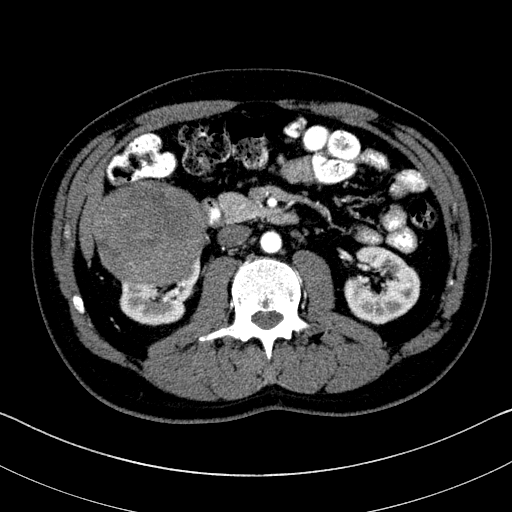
Picture 1: Contrast-enhanced CT (arterial phase), axial slice, soft-tissue window.
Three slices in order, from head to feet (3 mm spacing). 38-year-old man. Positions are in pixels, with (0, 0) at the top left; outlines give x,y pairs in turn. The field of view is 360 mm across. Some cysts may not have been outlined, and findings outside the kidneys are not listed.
Right renal mass: 8.3 × 7.5 cm; outline (142,181,159,181,188,192,196,199,206,216,208,240,189,276,164,287,139,286,120,281,102,266,93,233,93,217,104,196,110,192). The picture shows the right kidney, outline (198,260,198,277,191,295,184,302,183,313,179,319,167,323,147,324,136,321,124,313,119,303,122,283,139,287,166,287,167,291,189,276). The picture shows the left kidney, 5.5 cm in long axis; outline (370,246,384,248,401,257,416,272,419,283,418,297,412,307,403,314,380,323,356,316,344,294,344,285,351,277,362,277,365,285,375,294,386,289,389,274,359,260,356,255,362,248).
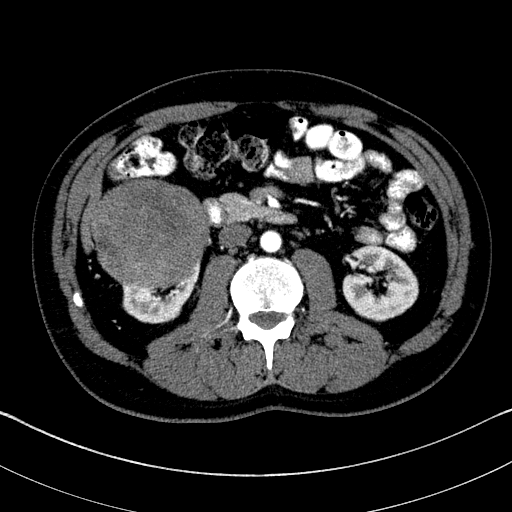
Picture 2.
Right renal mass: 8.6 × 7.8 cm; outline (145,179,160,180,185,188,197,197,207,215,209,242,189,277,164,288,147,288,120,284,102,269,95,248,91,214,103,194,119,184). The right kidney is seen; outline (199,263,197,279,189,298,174,319,157,323,144,322,130,315,124,308,123,286,147,289,169,287,162,291,158,290,158,293,163,296,173,288,172,286,189,277). The picture shows the left kidney, 5.5 cm in long axis; outline (366,246,383,247,398,256,409,267,417,284,416,298,410,307,401,313,383,320,368,318,357,313,344,297,342,285,344,277,350,274,364,276,367,279,368,289,376,295,385,292,389,281,386,271,375,270,367,263,357,262,353,254,359,248).
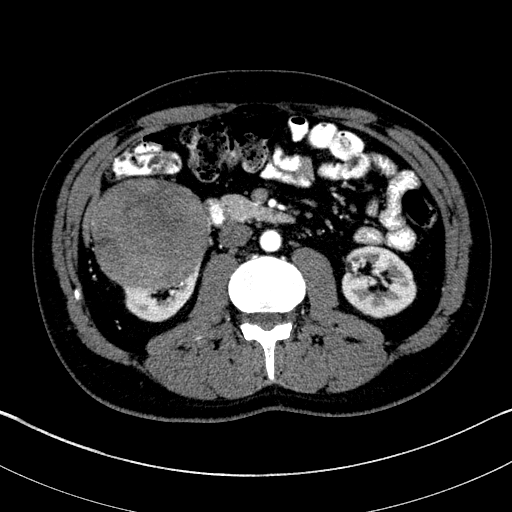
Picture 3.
Right renal mass: 8.9 × 7.9 cm; outline (144,178,173,182,190,190,206,209,210,223,210,243,199,267,178,285,156,290,127,288,112,281,101,270,93,251,94,241,87,214,95,200,119,182). Right kidney: outline (198,268,190,297,171,317,150,321,134,315,126,306,124,288,156,291,176,287). Left kidney: 5.6 × 4.7 cm; outline (357,248,384,248,410,268,415,286,414,298,410,304,394,314,376,317,364,313,347,300,342,290,342,278,349,267,348,256).
Pathology of the right renal mass: chromophobe RCC.